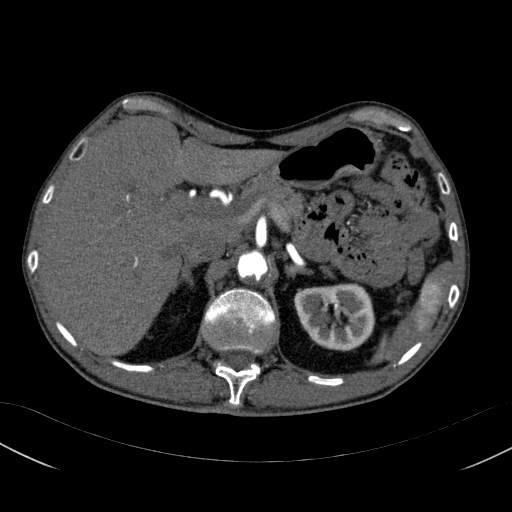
Picture 1: Axial slice of a contrast-enhanced CT (arterial phase), soft-tissue window (W 450, L 110), mean of 3 thin slices.
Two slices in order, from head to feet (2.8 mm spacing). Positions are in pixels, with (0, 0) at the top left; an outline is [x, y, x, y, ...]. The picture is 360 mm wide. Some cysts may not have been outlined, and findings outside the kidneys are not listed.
The picture shows the left kidney, 60 × 50 mm; outline [339, 284, 354, 284, 363, 287, 369, 296, 374, 322, 370, 335, 361, 345, 348, 350, 319, 345, 311, 339, 296, 313, 294, 297, 298, 291].
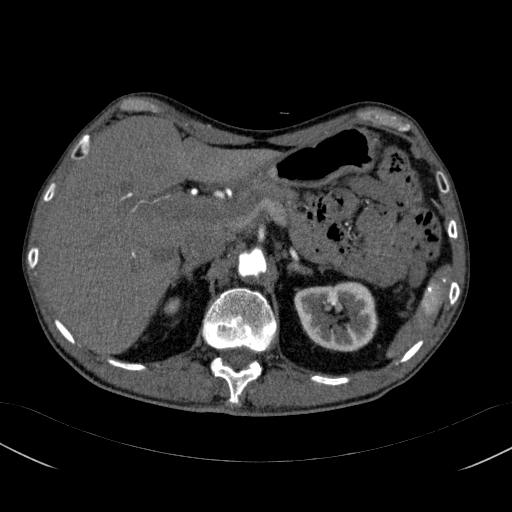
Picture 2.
The right kidney is seen (15 mm in long axis); outline [176, 296, 179, 299, 180, 305, 175, 314, 167, 315, 164, 313, 163, 307, 167, 300]. Left kidney: 63 × 51 mm; outline [345, 282, 361, 284, 372, 295, 378, 319, 377, 329, 366, 345, 356, 350, 340, 351, 318, 345, 303, 329, 294, 305, 296, 292, 309, 287, 334, 286].